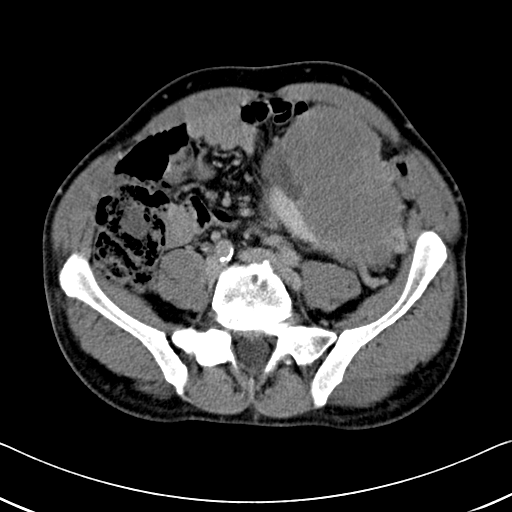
Picture 1: Contrast-enhanced CT (delayed phase), axial slice, soft-tissue window (W 300, L 70).
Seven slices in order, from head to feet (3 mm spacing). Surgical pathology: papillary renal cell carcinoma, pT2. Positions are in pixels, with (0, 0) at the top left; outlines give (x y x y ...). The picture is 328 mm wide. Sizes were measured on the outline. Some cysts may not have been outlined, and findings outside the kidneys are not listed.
FINDINGS:
1. Left kidney: outline (264 188 271 188 278 192 294 209 308 235 309 242 293 237 279 225 268 224 262 207).
2. The picture shows a tumor in the left kidney, 115 × 79 mm; outline (312 105 330 105 347 110 367 123 381 143 378 169 395 188 404 206 403 239 395 247 393 262 389 266 380 269 350 266 311 244 294 208 279 192 263 182 260 170 264 152 275 138 283 135 296 116).
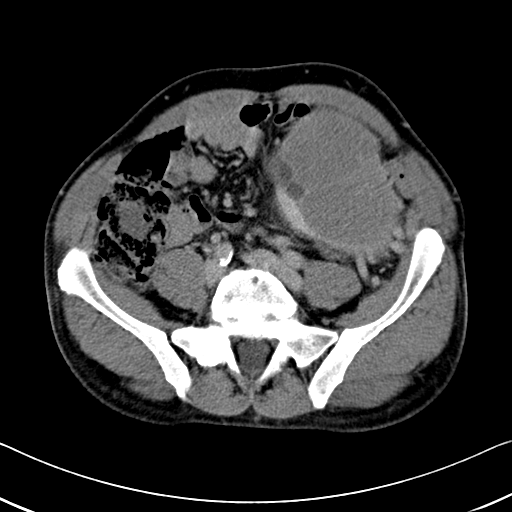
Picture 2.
FINDINGS:
1. The picture shows the left kidney, outline (274 190 278 191 292 207 306 235 294 230 277 212 273 199).
2. Tumor in the left kidney: 108 × 73 mm; outline (314 108 334 109 364 124 378 140 379 171 402 206 399 230 390 243 388 256 377 262 362 255 346 258 308 238 292 207 274 189 264 173 264 159 280 144 290 124).
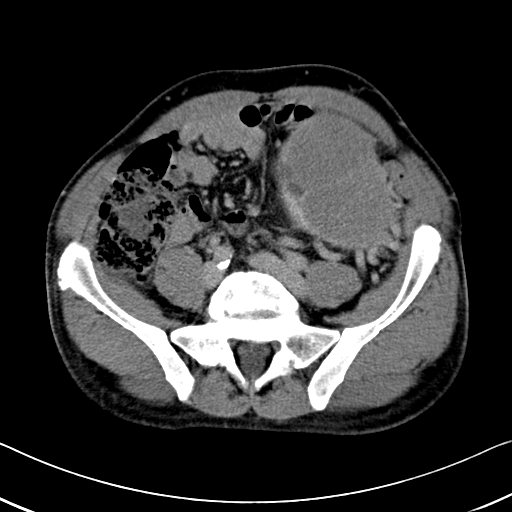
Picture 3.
FINDINGS:
1. The picture shows the left kidney, outline (280 197 286 201 290 212 294 215 295 220 290 218 284 208).
2. The picture shows a tumor in the left kidney, 97 × 70 mm; outline (316 111 335 112 349 118 374 138 379 176 383 179 385 189 391 194 398 208 398 223 392 227 389 238 383 246 346 251 331 246 304 231 296 223 294 214 280 196 279 188 270 172 270 165 297 122).
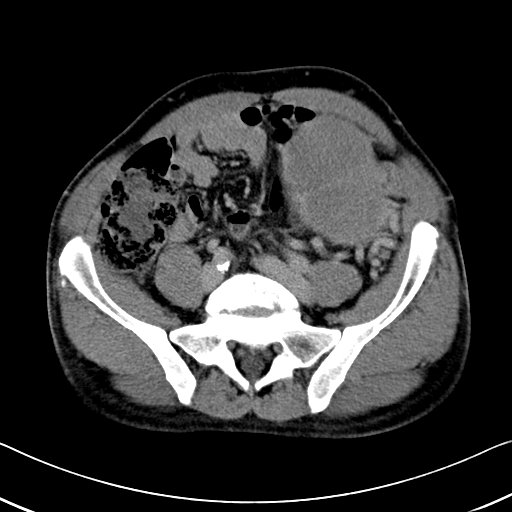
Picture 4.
FINDINGS: A tumor in the left kidney is seen (91 × 66 mm); outline (321 113 347 120 368 136 374 154 375 176 385 196 392 202 396 219 388 232 369 245 334 244 310 230 298 217 284 192 277 170 282 146 298 124).
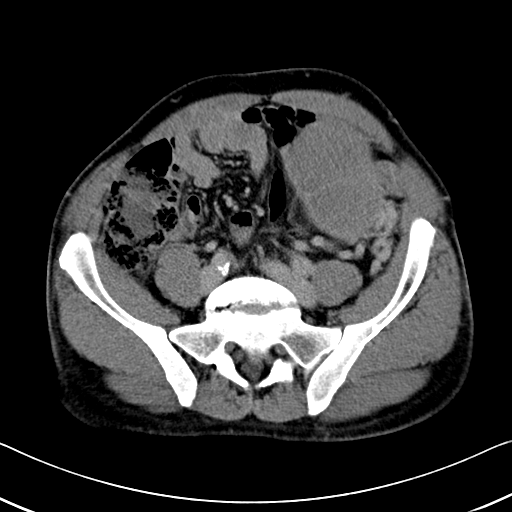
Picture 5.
FINDINGS: Edge of the tumor in the left kidney: 85 × 58 mm; outline (317 118 336 119 361 133 369 144 370 171 391 215 391 223 375 237 345 244 318 230 305 217 299 201 284 176 281 149 292 141 304 125).
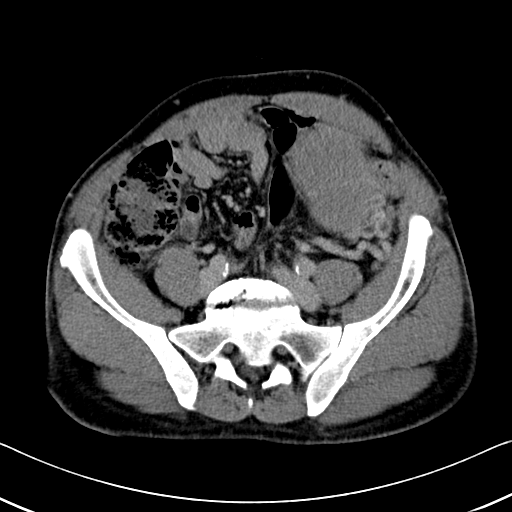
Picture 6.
FINDINGS: Edge of the tumor in the left kidney: 83 mm in long axis; outline (320 122 340 126 354 133 361 140 365 148 365 171 371 184 382 198 385 210 389 217 388 224 382 231 350 240 325 230 316 224 303 198 297 193 284 165 284 156 298 133).
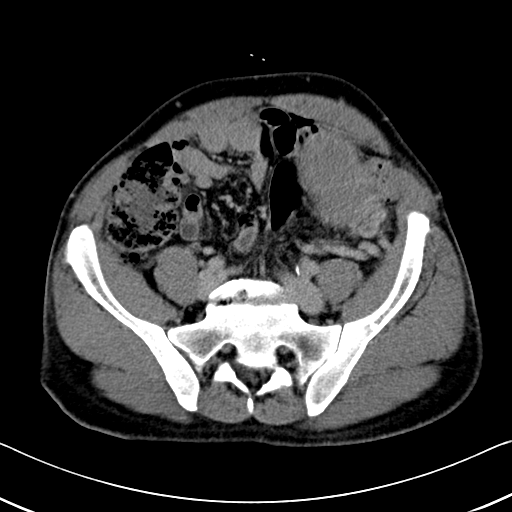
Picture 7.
FINDINGS: Edge of the tumor in the left kidney: 75 × 46 mm; outline (321 128 341 131 354 140 361 159 363 182 374 194 384 213 384 221 378 228 362 234 351 234 342 228 325 225 316 218 307 192 298 182 294 159 295 147 303 143 305 138).